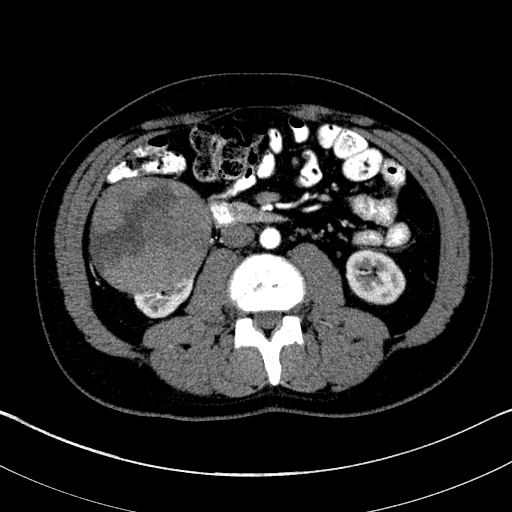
Picture 1: Contrast-enhanced CT (arterial phase), axial slice, soft-tissue window (W 300, L 70).
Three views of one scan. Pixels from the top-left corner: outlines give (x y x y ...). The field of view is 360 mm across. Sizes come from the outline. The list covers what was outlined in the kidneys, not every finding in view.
- Tumor in the right kidney: 9.0 × 8.5 cm, mean 50 HU; outline (153 177 183 183 204 199 210 216 210 242 201 265 193 277 169 290 131 294 112 286 95 267 90 251 93 214 102 192 116 183)
- Right kidney: averaging 130 HU; outline (193 277 188 297 166 316 149 317 135 305 134 294 173 290)
- Left kidney: 4.4 × 3.5 cm; outline (369 250 381 253 393 260 404 279 404 287 396 300 388 303 376 303 355 294 347 276 347 262 353 253)
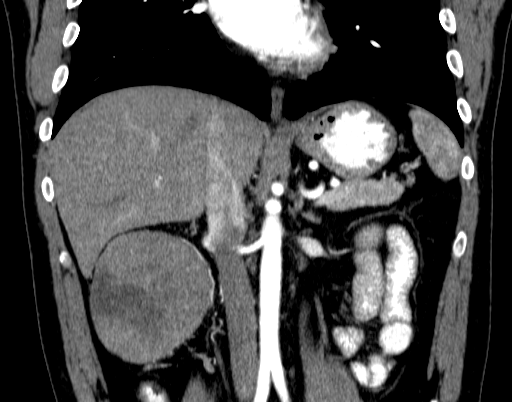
Picture 2: Coronal reformat of an arterial-phase CT, soft-tissue window (W 300, L 70).
- Tumor in the right kidney: 9.5 cm in long axis, mean 50 HU; outline (140 230 167 233 186 241 201 254 212 282 206 313 192 334 172 353 154 363 145 364 123 360 108 350 98 337 90 305 90 286 103 251 114 237)
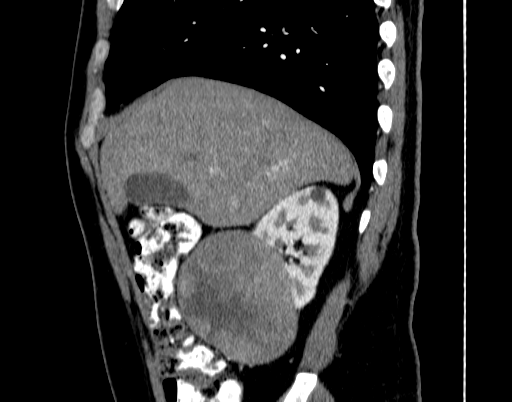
Picture 3: Arterial-phase CT, sagittal reformat, soft-tissue window (W 300, L 70).
- Tumor in the right kidney: 10.0 × 8.1 cm, about 55 HU; outline (223 230 251 232 266 240 285 263 292 284 292 303 297 311 297 330 286 351 268 363 251 365 228 360 221 352 194 334 181 312 177 289 179 271 198 243 211 233)
- Right kidney: outline (306 186 316 186 310 190 309 196 315 202 323 202 325 197 323 186 331 190 338 206 335 242 331 256 319 277 315 296 298 310 295 309 293 303 293 284 283 258 266 240 252 232 261 216 279 200 295 190)
In three dimensions the tumor in the right kidney is 9.1 × 8.6 cm across and 9.8 cm from top to bottom, with a volume near 360 mL. Its size fits the recorded stage, pT2.
Tissue diagnosis of the tumor in the right kidney: chromophobe RCC.